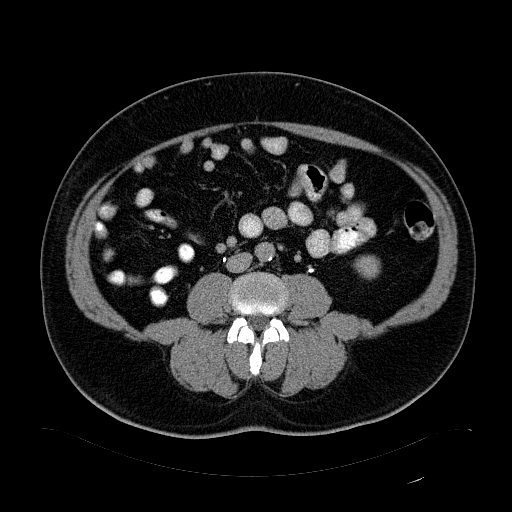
Axial slice of a contrast-enhanced CT (delayed phase), soft-tissue window.
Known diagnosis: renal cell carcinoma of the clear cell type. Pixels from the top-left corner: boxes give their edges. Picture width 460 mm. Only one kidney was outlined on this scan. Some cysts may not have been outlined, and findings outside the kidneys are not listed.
Left kidney: 25 × 22 mm; box (left=353, top=255, right=380, bottom=279).